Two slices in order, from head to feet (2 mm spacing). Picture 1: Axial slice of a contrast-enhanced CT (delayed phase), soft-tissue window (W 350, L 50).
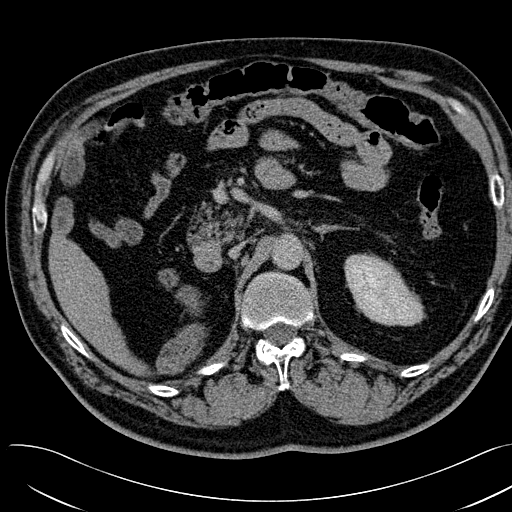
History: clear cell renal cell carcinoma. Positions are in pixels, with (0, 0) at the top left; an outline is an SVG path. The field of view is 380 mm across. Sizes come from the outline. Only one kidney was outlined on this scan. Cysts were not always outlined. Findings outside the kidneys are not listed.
The left kidney is seen (72 × 41 mm); outline M366 254L389 263L399 273L409 290L419 298L424 316L420 322L410 325H387L369 319L357 308L347 286L345 273L346 259L352 255Z.
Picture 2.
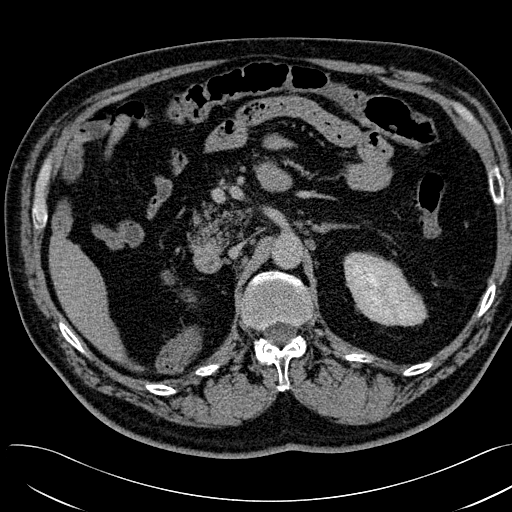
The picture shows the left kidney, 75 × 43 mm; outline M355 252L367 253L393 262L401 269L409 285L420 294L426 310V317L420 323L405 326L385 325L366 316L356 308L346 284L344 262L346 256Z.